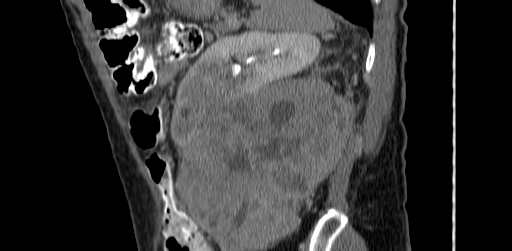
Contrast-enhanced CT (delayed phase), sagittal reformat, soft-tissue window.
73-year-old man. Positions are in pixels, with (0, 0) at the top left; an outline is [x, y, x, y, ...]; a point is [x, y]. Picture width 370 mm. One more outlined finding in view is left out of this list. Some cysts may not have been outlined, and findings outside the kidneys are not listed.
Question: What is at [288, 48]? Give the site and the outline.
Answer: Left kidney; outline [243, 31, 297, 31, 310, 33, 318, 38, 320, 45, 317, 56, 300, 72, 263, 83, 254, 89, 246, 89, 233, 84, 227, 77, 209, 73, 189, 81, 180, 103, 176, 101, 174, 106, 177, 87, 188, 69, 217, 38].